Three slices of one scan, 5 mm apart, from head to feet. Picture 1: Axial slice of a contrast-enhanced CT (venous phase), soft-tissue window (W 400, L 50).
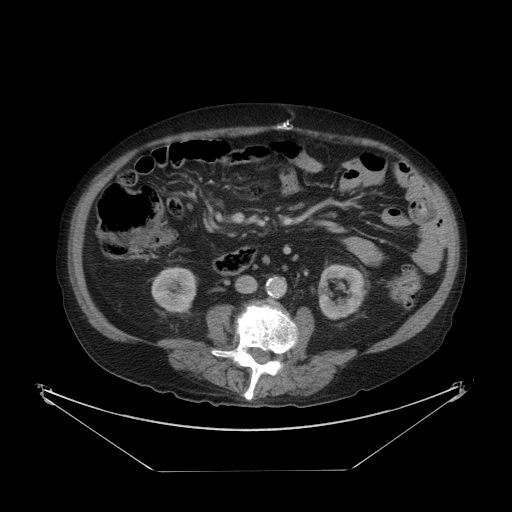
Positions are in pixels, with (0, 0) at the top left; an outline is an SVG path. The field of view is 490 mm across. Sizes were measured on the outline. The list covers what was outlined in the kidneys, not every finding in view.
- Right kidney: 46 × 45 mm, averaging 80 HU; outline M169 267H181L190 270L195 278V295L190 308L184 312H172L165 309L154 301L151 293V287L154 277L161 270Z
- Left kidney: 54 mm in long axis, about 70 HU; outline M338 264L353 267L360 271L364 278L365 293L356 311L333 319L322 312L317 289L323 270L330 265Z
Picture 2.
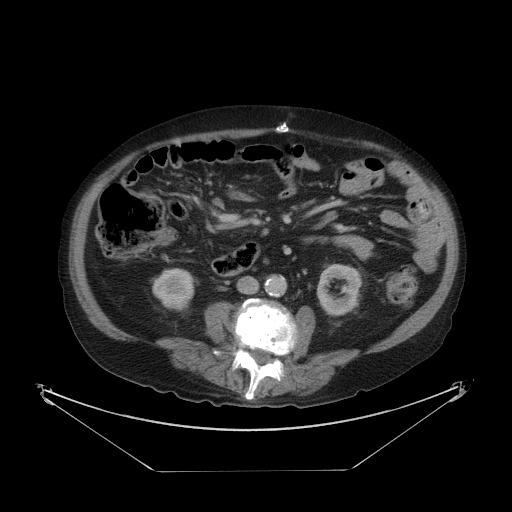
- Right kidney: 43 × 42 mm, averaging 90 HU; outline M179 268L188 271L193 277V295L184 309H169L162 306L152 291L154 279L163 270Z
- Left kidney: 52 mm in long axis, about 75 HU; outline M332 264H341L353 267L360 274V298L358 306L352 311L332 316L325 313L317 296V285L325 268Z
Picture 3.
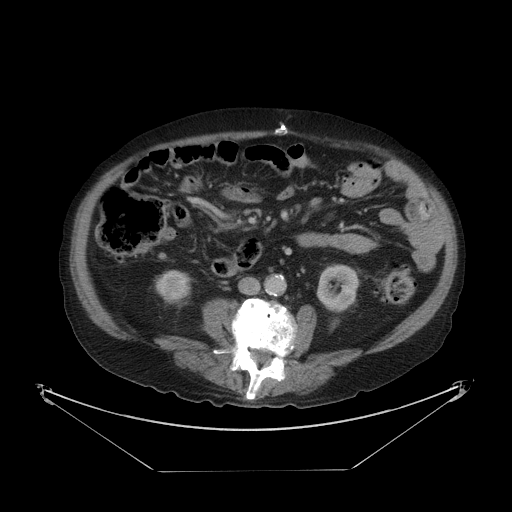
- Right kidney: 36 × 32 mm, averaging 80 HU; outline M168 270H178L184 272L190 278V294L176 303L165 302L155 291L154 288L156 279Z
- Left kidney: 47 × 39 mm, about 80 HU; outline M337 264L345 265L353 269L356 272L359 282L356 289L355 302L348 308L339 312L327 309L317 296V286L322 271L329 266Z